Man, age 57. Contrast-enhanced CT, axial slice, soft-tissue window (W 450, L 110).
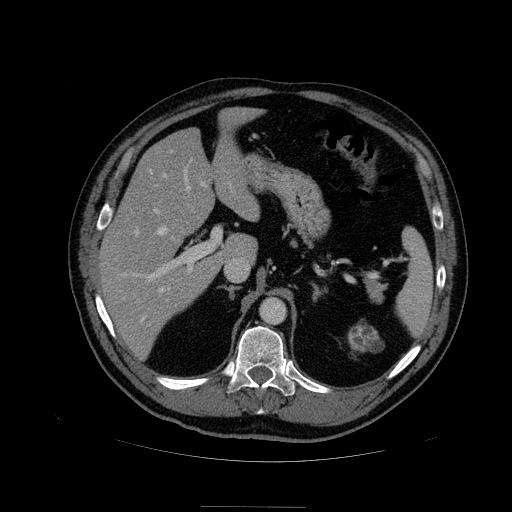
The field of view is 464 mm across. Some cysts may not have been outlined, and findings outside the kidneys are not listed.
- Mass in the upper pole of the left kidney: 3.7 cm in long axis, mean 60 HU
Pathology of the mass in the upper pole of the left kidney: clear cell renal cell carcinoma.